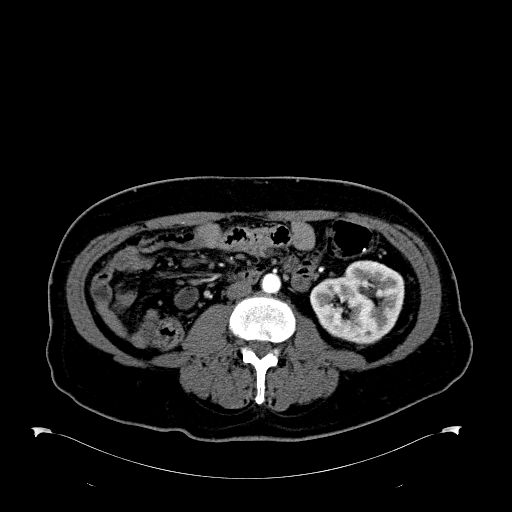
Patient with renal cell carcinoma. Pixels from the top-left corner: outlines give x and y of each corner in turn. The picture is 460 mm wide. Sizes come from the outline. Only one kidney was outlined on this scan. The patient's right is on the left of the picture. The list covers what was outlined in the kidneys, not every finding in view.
Left kidney: 8.6 × 7.5 cm; <outline>356 261 376 261 396 271 401 276 404 286 401 309 394 325 377 341 368 344 347 341 331 335 321 325 310 300 314 286 326 279 342 275 347 266</outline>.
Axial slice of an arterial-phase CT, soft-tissue window (W 300, L 70).